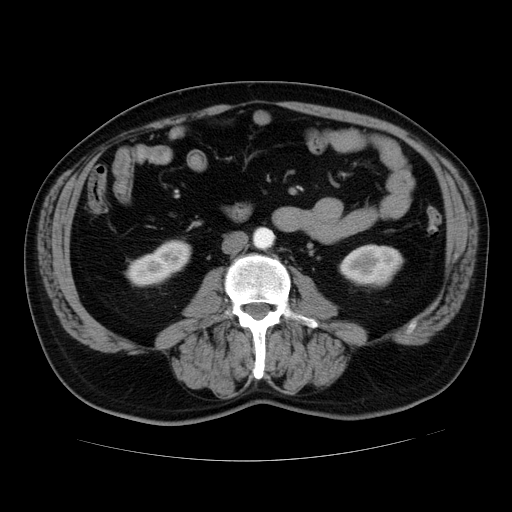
Picture 1: Contrast-enhanced CT, axial slice, soft-tissue window.
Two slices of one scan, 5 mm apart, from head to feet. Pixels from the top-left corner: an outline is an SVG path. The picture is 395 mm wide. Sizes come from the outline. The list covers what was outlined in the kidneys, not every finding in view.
The right kidney is seen (5.6 × 2.5 cm); outline M182 240L190 245L189 261L158 284L136 286L125 275L130 262L153 252L166 241Z. The picture shows the left kidney, 5.0 × 3.4 cm; outline M369 244L394 248L402 259L400 268L391 280L379 287L359 285L350 281L340 272V263L350 252Z.
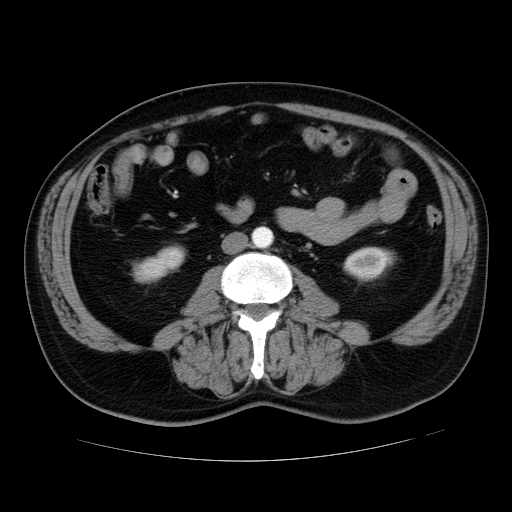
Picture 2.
Right kidney: 4.6 × 2.0 cm; outline M179 245L184 248L186 253L184 261L176 270L156 281L147 283L138 282L134 280L132 269L134 262L155 256L158 250L167 246Z. The picture shows the left kidney, 4.2 cm in long axis; outline M365 247H376L394 252L395 261L381 276L371 280H359L343 268L349 254Z.